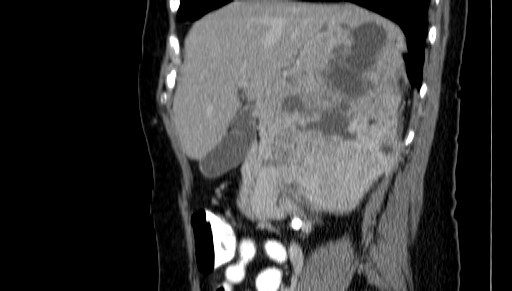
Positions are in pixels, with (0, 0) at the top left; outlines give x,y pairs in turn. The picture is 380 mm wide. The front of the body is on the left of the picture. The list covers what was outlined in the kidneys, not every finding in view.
- Right renal mass: 150 × 110 mm, about 100 HU; outline (345,14,354,20,374,22,381,26,388,40,390,54,399,61,397,75,401,97,397,110,401,149,393,170,379,178,353,209,346,213,313,213,291,194,280,195,277,193,272,164,265,155,268,135,255,114,255,106,258,97,275,76,293,65,303,45,324,29,334,16)
Pathology of the right renal mass: clear cell RCC.
Sagittal reformat of a delayed-phase CT, soft-tissue window (W 400, L 90).